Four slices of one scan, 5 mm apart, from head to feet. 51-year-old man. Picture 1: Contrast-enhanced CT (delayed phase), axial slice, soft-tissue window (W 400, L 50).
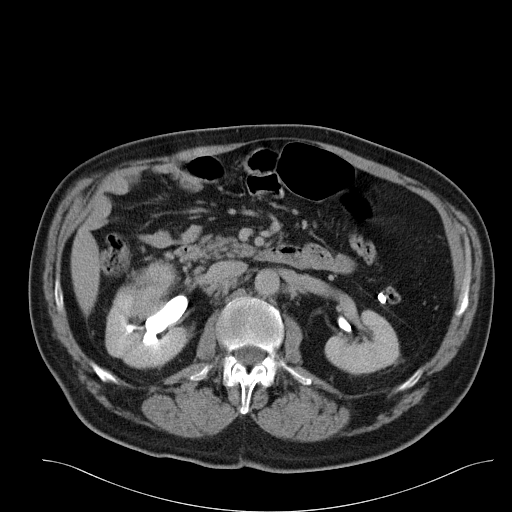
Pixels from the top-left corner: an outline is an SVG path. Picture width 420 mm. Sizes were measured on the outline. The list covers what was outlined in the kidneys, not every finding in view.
- Right kidney: 78 × 72 mm; outline M130 283L136 302L150 308L157 306L170 287L169 297L180 294L186 299V312L181 324L185 327L186 344L175 357L160 367H132L107 351L106 318L115 295L123 285Z
- Edge of the mass in the right kidney: 42 × 30 mm; outline M163 261L174 266L175 282L160 297L155 307L138 303L131 284L133 273L151 262Z
- Left kidney: 62 mm in long axis, averaging 105 HU; outline M353 304L358 314L368 309L383 316L398 339L399 356L396 363L360 374H351L333 365L326 357V340L334 333L333 328L339 330L337 319L342 312Z
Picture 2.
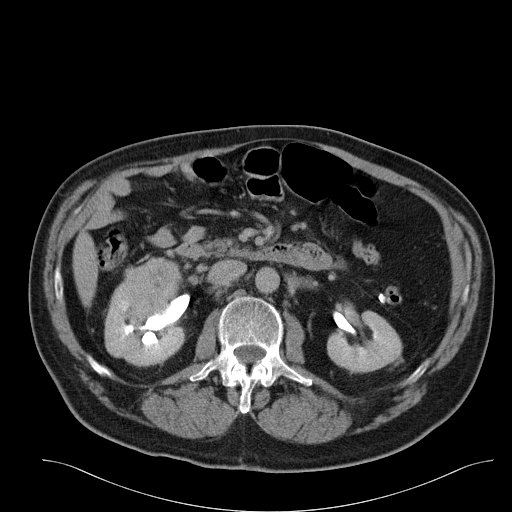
- Right kidney: 75 × 74 mm; outline M122 282L134 309L145 314L163 312L169 301L177 294L179 295L175 301L177 307L186 308L180 321L185 333L184 342L163 363L139 367L122 357H113L107 351L104 343V321L112 293Z
- Edge of the mass in the right kidney: 52 × 46 mm; outline M153 257H163L176 262L182 282L177 293L169 300L165 310L161 312L145 314L134 309L130 303L123 283L125 269L139 265Z
- Left kidney: 63 × 55 mm, about 130 HU; outline M350 304L354 305L359 315L368 310L379 314L398 334L402 348L400 355L392 363L372 371L352 373L328 357L326 348L328 336L335 330V318Z
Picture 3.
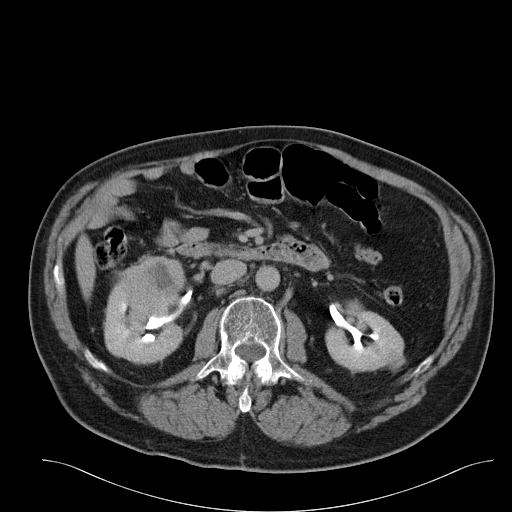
- Right kidney: 74 × 63 mm, averaging 135 HU; outline M112 286L120 290L125 303L134 313L145 316L164 315L173 305L175 309H181L175 322L182 328L183 336L175 351L161 361L148 364H135L112 355L105 346L103 323Z
- Mass in the right kidney: 60 × 49 mm, averaging 75 HU; outline M149 256H165L181 263L186 281L175 303L164 314L145 315L133 312L125 303L120 289L113 285L115 272Z
- Left kidney: 66 × 57 mm; outline M356 300L365 309L384 317L402 338V352L390 349L384 357L385 367L351 372L330 356L326 346V331L348 301Z
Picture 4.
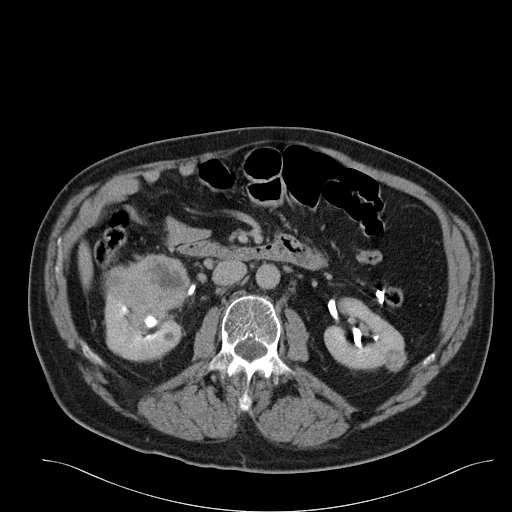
- Right kidney: 71 mm in long axis, mean 115 HU; outline M105 297H113L129 307L134 315L160 317L169 312L175 315V322L181 325L182 331L179 341L163 357L150 361H135L113 353L107 346L105 338Z
- Mass in the right kidney: 72 mm in long axis, averaging 70 HU; outline M147 254H163L183 263L189 284L180 307L161 316L135 314L113 297L104 296L103 272L113 266L135 261Z
- Left kidney: about 120 HU; outline M355 298L388 322L402 336L403 349L390 346L382 354L384 365L373 369H353L338 362L326 347L324 334L327 326L334 324V318L338 315L345 329L347 340L352 343L347 316L339 312L341 299Z
Tissue diagnosis of the mass in the right kidney: clear cell RCC.